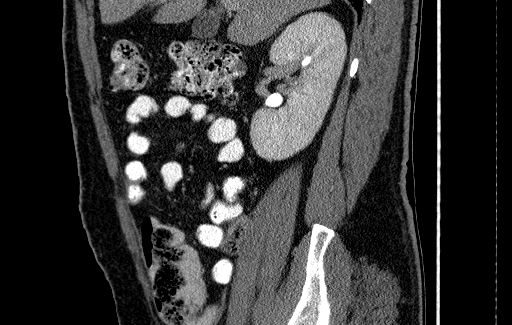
Delayed-phase CT, sagittal reformat, soft-tissue window.
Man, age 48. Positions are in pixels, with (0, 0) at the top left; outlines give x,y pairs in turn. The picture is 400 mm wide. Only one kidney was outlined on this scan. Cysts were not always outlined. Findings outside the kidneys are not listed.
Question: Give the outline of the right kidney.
Answer: Outline (313,12,326,13,340,22,347,47,331,101,320,127,308,145,288,157,268,160,254,149,250,132,253,114,260,108,271,105,276,87,283,82,282,79,272,77,274,65,270,59,271,46,285,27,301,16), 124 mm in long axis.